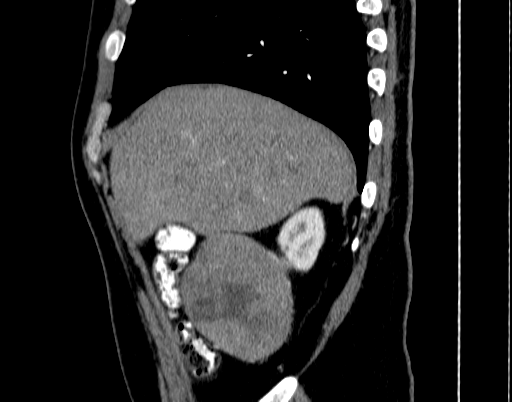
TECHNIQUE: Sagittal reformat of a contrast-enhanced CT (arterial phase), soft-tissue window.
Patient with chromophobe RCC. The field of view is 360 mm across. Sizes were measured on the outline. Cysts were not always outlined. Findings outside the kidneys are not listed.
FINDINGS:
1. Mass in the right kidney: 96 mm in long axis.
2. The right kidney is seen (50 × 32 mm).